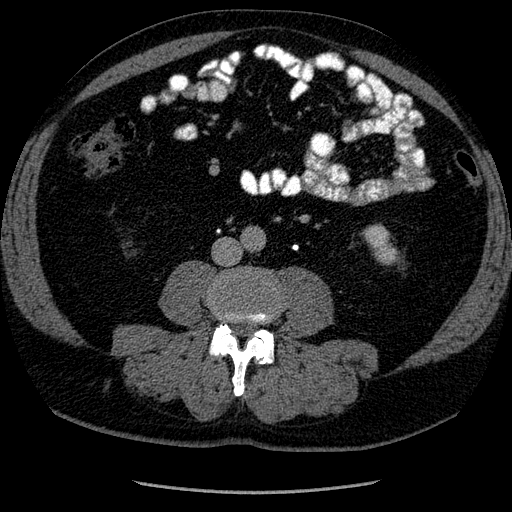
Picture 1: Axial slice of a contrast-enhanced CT (delayed phase), soft-tissue window.
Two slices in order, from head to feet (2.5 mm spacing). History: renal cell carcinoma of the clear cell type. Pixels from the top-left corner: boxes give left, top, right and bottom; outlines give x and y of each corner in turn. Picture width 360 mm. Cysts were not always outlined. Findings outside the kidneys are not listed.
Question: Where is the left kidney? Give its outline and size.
Answer: <outline>372 224 380 224 389 231 391 237 391 241 397 248 400 256 399 261 394 265 383 266 375 261 371 255 366 243 360 234 360 232 366 226</outline>, 3.4 × 2.1 cm.
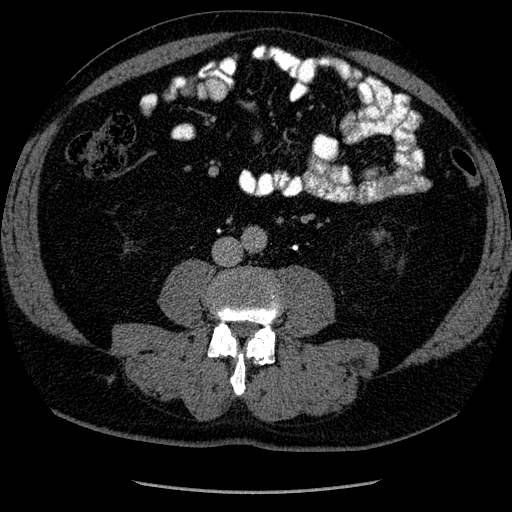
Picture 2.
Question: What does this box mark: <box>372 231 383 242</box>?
Answer: Left kidney, 1.0 × 0.9 cm.